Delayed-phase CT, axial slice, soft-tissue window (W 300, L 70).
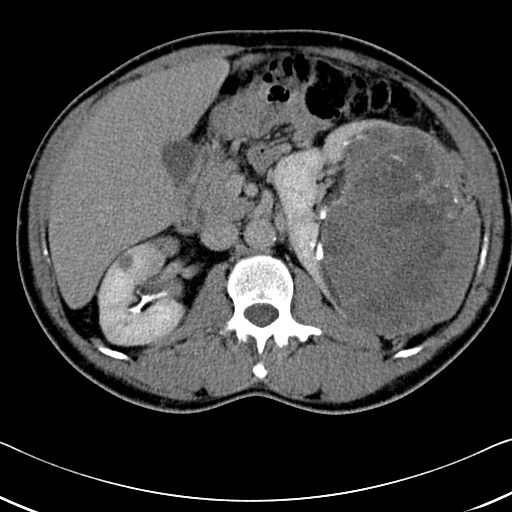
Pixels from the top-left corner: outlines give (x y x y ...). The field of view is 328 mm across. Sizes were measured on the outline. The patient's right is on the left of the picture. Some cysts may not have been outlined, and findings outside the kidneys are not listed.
| Finding | Details | Position |
|---|---|---|
| Right kidney | 70 mm in long axis, about 125 HU | outline (149 241 152 248 164 257 166 265 174 261 183 267 185 276 152 271 146 275 140 286 151 293 163 291 169 296 179 294 182 288 182 294 178 299 183 304 185 313 170 334 156 342 143 345 111 343 105 338 99 323 97 296 106 270 112 262 116 261 118 267 124 271 129 269 133 257 124 252 139 243) |
| Left kidney | – | outline (353 124 351 134 343 147 337 183 326 190 327 197 335 190 335 192 329 201 319 228 321 255 319 265 324 290 304 269 290 246 286 219 273 184 273 171 277 161 287 154 312 146 320 147 331 133) |
| Left renal mass | 142 × 104 mm, mean 45 HU | outline (365 120 383 120 415 126 436 137 447 149 457 154 461 164 463 184 461 190 467 199 472 201 477 209 480 220 477 256 459 307 450 319 434 324 430 328 410 336 385 337 346 320 331 299 321 273 321 224 336 193 344 147 352 134 353 125) |
Pathology of the left renal mass: papillary RCC.